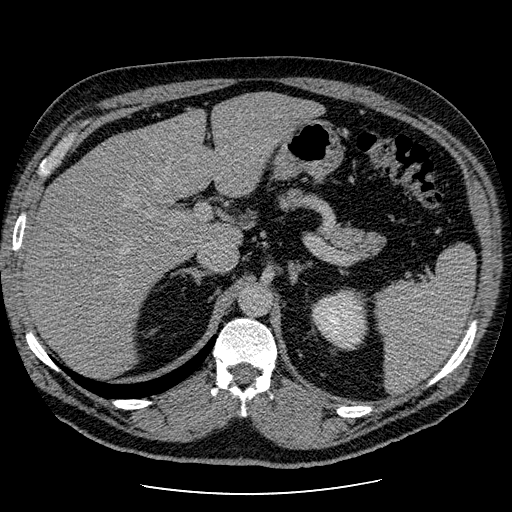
Picture 1: Axial slice of a delayed-phase CT, soft-tissue window.
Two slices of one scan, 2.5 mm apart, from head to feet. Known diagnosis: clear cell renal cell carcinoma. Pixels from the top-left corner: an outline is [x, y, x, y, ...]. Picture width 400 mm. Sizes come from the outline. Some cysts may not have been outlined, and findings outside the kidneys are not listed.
FINDINGS: Left kidney: 49 × 45 mm; outline [348, 289, 362, 294, 368, 328, 362, 343, 351, 349, 336, 347, 328, 342, 313, 322, 311, 315, 312, 305, 326, 295].
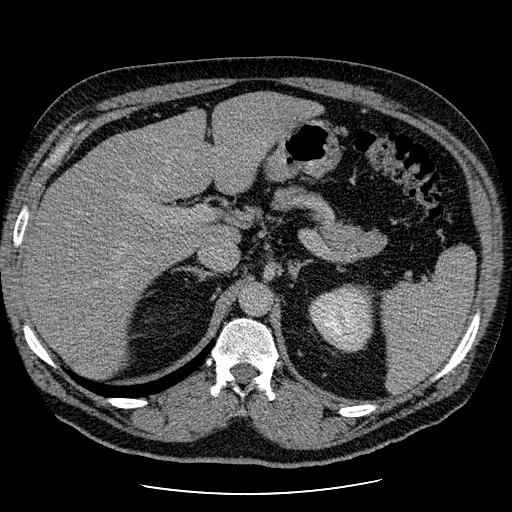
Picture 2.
FINDINGS: The left kidney is seen (56 × 54 mm); outline [349, 283, 367, 286, 370, 290, 373, 326, 372, 335, 366, 347, 348, 352, 334, 347, 323, 339, 310, 319, 308, 308, 316, 297].